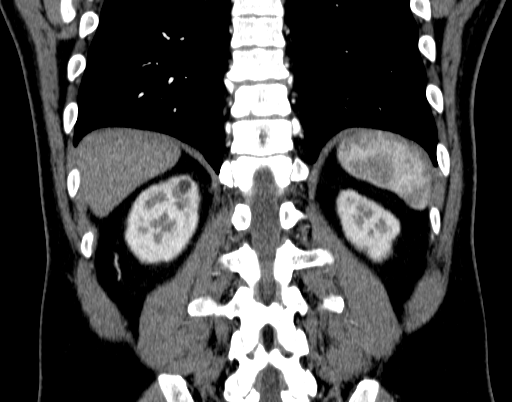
Arterial-phase CT, coronal reformat, soft-tissue window.
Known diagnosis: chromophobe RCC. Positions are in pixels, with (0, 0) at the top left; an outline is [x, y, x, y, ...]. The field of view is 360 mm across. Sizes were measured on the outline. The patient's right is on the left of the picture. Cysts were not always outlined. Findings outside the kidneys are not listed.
- Right kidney: 6.9 × 4.8 cm; outline [175, 176, 189, 176, 196, 183, 199, 198, 194, 232, 174, 258, 165, 262, 142, 262, 129, 248, 125, 238, 128, 214, 135, 199, 149, 186]
- Left kidney: 5.7 × 3.5 cm; outline [341, 190, 354, 190, 378, 203, 397, 219, 399, 231, 383, 258, 371, 258, 366, 250, 354, 245, 343, 232, 337, 210, 337, 200]